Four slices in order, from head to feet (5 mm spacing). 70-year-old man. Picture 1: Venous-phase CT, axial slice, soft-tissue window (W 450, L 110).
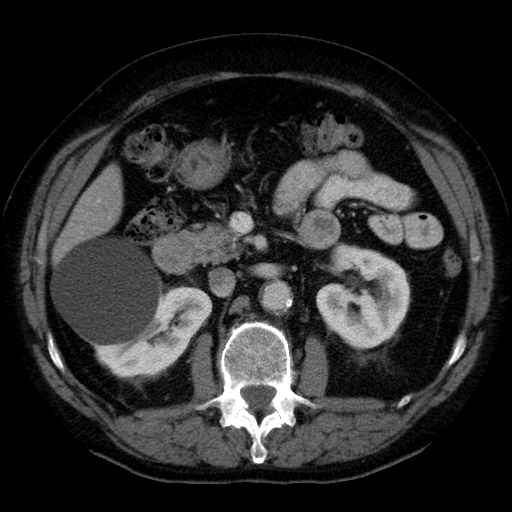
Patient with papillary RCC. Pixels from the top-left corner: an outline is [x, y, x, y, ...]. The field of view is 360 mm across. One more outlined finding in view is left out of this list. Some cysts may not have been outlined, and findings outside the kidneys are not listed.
A right renal cyst is seen (80 mm in long axis, averaging 10 HU); outline [102, 237, 132, 240, 153, 264, 162, 285, 154, 319, 138, 338, 107, 345, 90, 342, 76, 332, 53, 302, 50, 288, 53, 269, 66, 253, 83, 242]. The right kidney is seen; outline [187, 286, 201, 289, 209, 296, 211, 310, 209, 317, 176, 362, 160, 373, 148, 377, 136, 375, 118, 378, 98, 363, 91, 343, 108, 346, 139, 338, 154, 321, 163, 290]. The left kidney is seen (77 × 67 mm); outline [339, 244, 378, 252, 398, 263, 406, 274, 410, 287, 409, 307, 395, 334, 378, 346, 367, 349, 350, 347, 328, 329, 317, 307, 316, 295, 320, 287, 331, 283, 344, 282, 343, 279, 330, 270, 332, 252].
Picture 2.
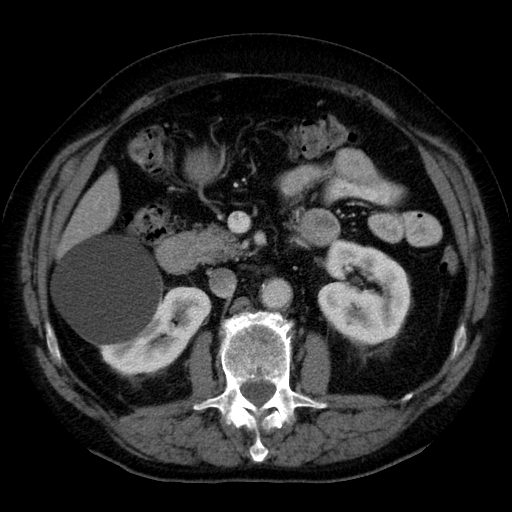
Right renal cyst: 81 × 78 mm, about 5 HU; outline [92, 237, 133, 237, 155, 261, 163, 286, 153, 319, 140, 335, 124, 342, 97, 346, 74, 330, 53, 301, 51, 281, 56, 262, 72, 247]. The picture shows the right kidney, outline [186, 286, 196, 287, 207, 294, 211, 306, 209, 314, 172, 364, 155, 372, 125, 375, 116, 373, 102, 362, 97, 347, 124, 343, 140, 335, 153, 319, 162, 295, 167, 290]. The picture shows the left kidney, 80 × 65 mm; outline [345, 240, 377, 248, 398, 262, 409, 281, 411, 302, 395, 337, 374, 345, 355, 343, 337, 332, 323, 316, 318, 302, 318, 292, 321, 286, 334, 279, 324, 266, 328, 248, 333, 242].
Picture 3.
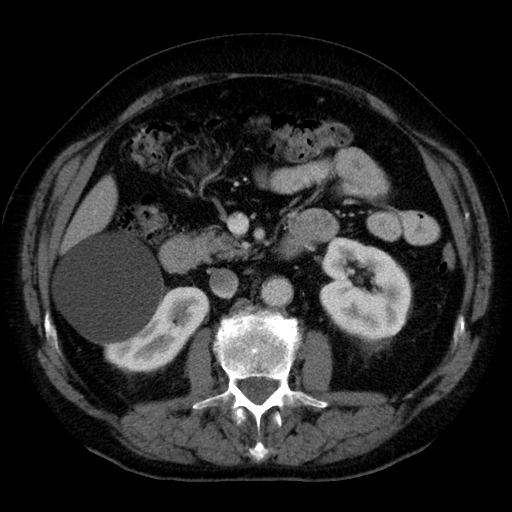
Right renal cyst: 82 mm in long axis, averaging 5 HU; outline [124, 231, 138, 238, 154, 257, 162, 278, 163, 293, 155, 313, 138, 335, 101, 345, 81, 335, 56, 305, 52, 291, 53, 276, 70, 247, 94, 235]. The right kidney is seen; outline [191, 286, 206, 294, 209, 303, 208, 313, 171, 362, 155, 370, 131, 372, 115, 367, 104, 358, 102, 346, 138, 335, 155, 314, 168, 290]. The picture shows the left kidney, 81 mm in long axis; outline [334, 238, 347, 238, 380, 248, 399, 263, 409, 278, 411, 304, 405, 323, 395, 335, 374, 340, 360, 339, 341, 331, 327, 315, 320, 301, 320, 291, 331, 279, 324, 272, 322, 262, 328, 243].
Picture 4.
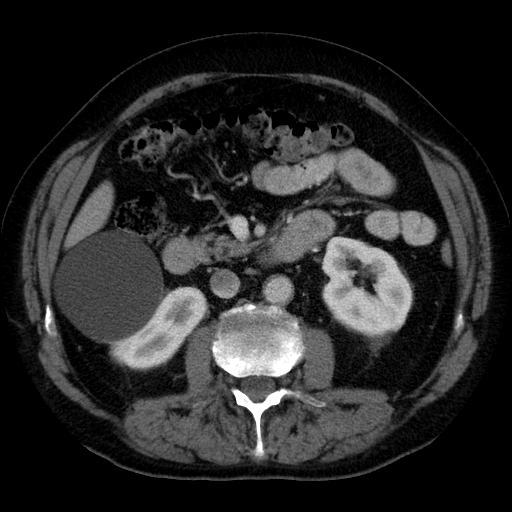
Right renal cyst: 81 × 78 mm, mean 5 HU; outline [120, 229, 138, 235, 153, 253, 162, 278, 163, 294, 155, 313, 142, 330, 123, 339, 103, 342, 84, 334, 64, 314, 55, 298, 53, 281, 71, 247, 98, 232]. Right kidney: outline [188, 286, 204, 293, 207, 308, 203, 318, 166, 363, 145, 370, 135, 370, 112, 361, 108, 343, 126, 339, 142, 330, 167, 291]. The left kidney is seen (80 × 60 mm); outline [335, 237, 356, 239, 382, 248, 394, 257, 409, 280, 413, 293, 412, 305, 399, 330, 370, 337, 347, 329, 333, 318, 322, 298, 322, 289, 328, 281, 322, 268, 328, 241].